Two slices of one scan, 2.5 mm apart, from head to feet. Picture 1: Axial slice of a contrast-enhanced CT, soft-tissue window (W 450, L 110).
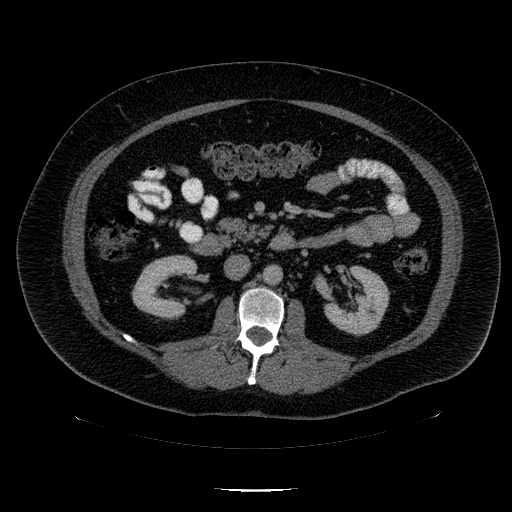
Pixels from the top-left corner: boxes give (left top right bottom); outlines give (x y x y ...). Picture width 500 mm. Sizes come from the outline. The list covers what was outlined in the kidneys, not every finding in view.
- Right kidney: averaging 135 HU; outline (177 254 190 257 195 261 195 278 184 274 176 274 157 288 161 297 187 302 185 312 178 319 163 319 135 306 131 292 145 266 161 257)
- Left kidney: 69 × 64 mm, mean 120 HU; outline (353 266 365 267 379 275 389 293 388 305 379 325 360 336 337 328 323 311 323 303 327 301 324 297 331 290 340 306 351 309 345 305 350 299 343 279)
- Outer part of the left renal cyst: 8 mm in long axis; box (368 309 375 313)
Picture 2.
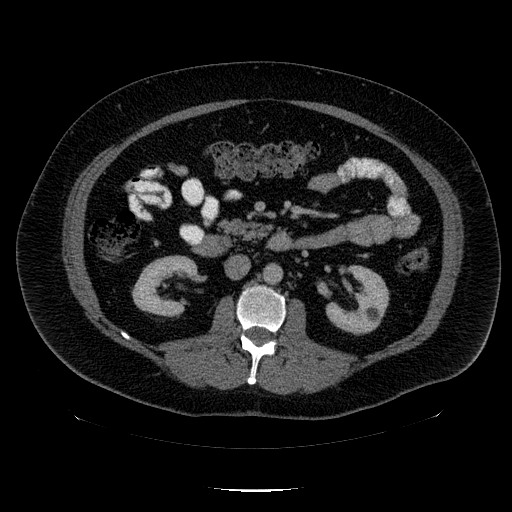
- Right kidney: averaging 135 HU; outline (174 255 185 256 193 260 196 265 196 280 183 273 175 274 164 280 157 287 157 294 160 297 187 302 183 312 178 316 161 316 145 312 136 306 131 291 147 264 158 258)
- Left kidney (part 1 of 2): box (327 292 332 299)
- Left kidney (part 2 of 2): averaging 135 HU; outline (352 265 369 268 379 274 388 291 388 305 379 325 372 331 359 335 346 332 335 326 327 317 325 308 327 303 332 301 345 310 357 308 355 299 350 296 343 284 345 279 349 282 353 291 360 291 358 288 360 283 352 274 347 273 347 267)
- Left renal cyst: 16 × 14 mm, averaging 25 HU; outline (368 307 375 307 379 312 379 319 374 321 367 319 366 309)